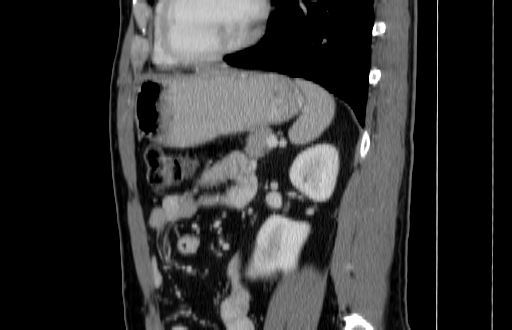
Contrast-enhanced CT, sagittal reformat, soft-tissue window (W 400, L 90).
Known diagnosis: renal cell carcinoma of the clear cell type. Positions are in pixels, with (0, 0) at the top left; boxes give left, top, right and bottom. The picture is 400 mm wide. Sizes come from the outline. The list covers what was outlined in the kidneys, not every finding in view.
The edge of the left renal mass is seen (4.0 cm in long axis); <box>244 250 294 283</box>. Left kidney (part 1 of 2): 4.9 cm in long axis; <box>253 215 311 265</box>. The picture shows the left kidney (part 2 of 2), 4.9 cm in long axis; <box>289 144 339 201</box>.